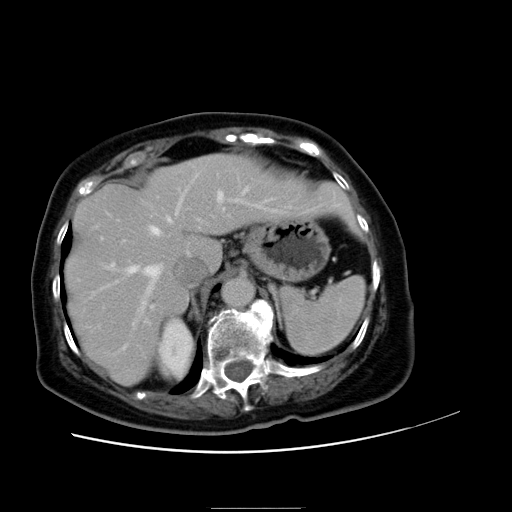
Picture 1: Axial slice of a contrast-enhanced CT (venous phase), soft-tissue window.
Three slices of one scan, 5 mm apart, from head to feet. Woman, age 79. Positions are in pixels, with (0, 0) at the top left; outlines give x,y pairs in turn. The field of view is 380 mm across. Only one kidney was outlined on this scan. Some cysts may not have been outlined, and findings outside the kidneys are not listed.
- Right kidney: 49 × 27 mm; outline (178,317,190,330,195,349,187,374,182,380,174,382,163,379,158,371,158,349,164,323,170,318)
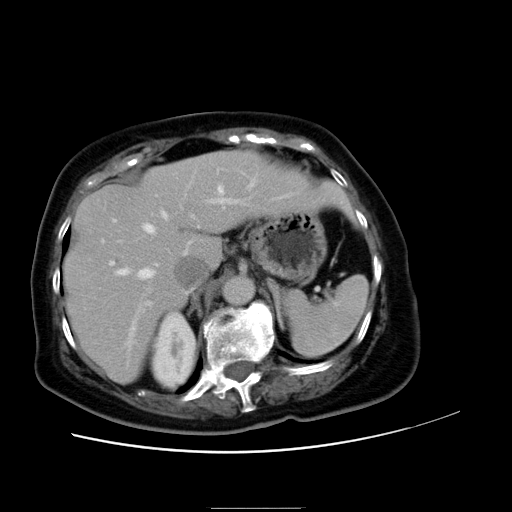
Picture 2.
- Right kidney: 58 × 33 mm; outline (169,312,179,312,195,336,196,357,185,382,170,389,155,379,151,370,151,359,162,319)
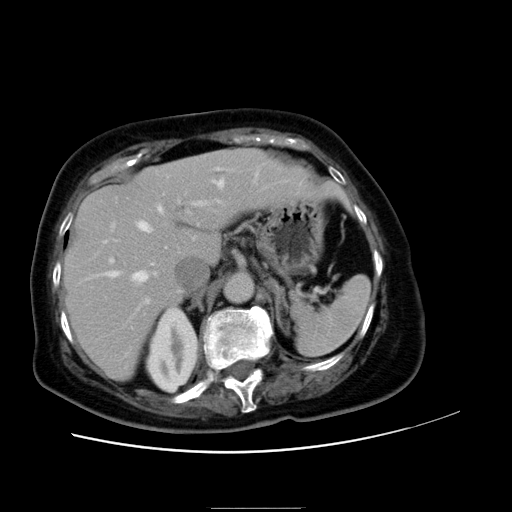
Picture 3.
- Right kidney: 64 mm in long axis; outline (176,307,185,312,195,331,198,356,188,381,174,392,169,392,151,380,144,363,161,314,168,308)